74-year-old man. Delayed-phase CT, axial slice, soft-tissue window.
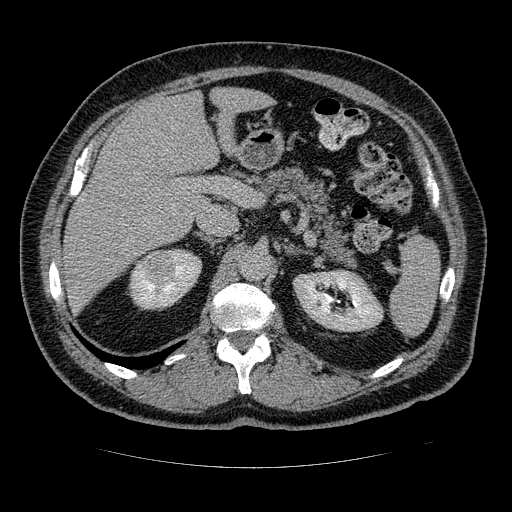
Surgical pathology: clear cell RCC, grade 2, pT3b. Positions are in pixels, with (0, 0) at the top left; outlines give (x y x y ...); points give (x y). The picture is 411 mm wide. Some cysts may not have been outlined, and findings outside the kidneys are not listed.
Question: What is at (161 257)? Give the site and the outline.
Answer: Right renal mass, 31 mm in long axis; outline (158 249 164 249 170 251 177 265 176 276 172 282 164 286 156 286 144 278 141 268 142 258 149 252).
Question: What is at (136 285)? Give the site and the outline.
Answer: Right kidney; outline (166 249 186 249 200 257 202 266 192 289 176 303 162 309 140 309 134 304 128 292 131 271 142 257 140 268 144 278 155 286 163 287 173 281 178 272 174 257).
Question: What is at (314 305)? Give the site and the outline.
Answer: Left kidney, 80 × 50 mm; outline (319 271 352 271 364 279 383 308 383 318 376 326 362 331 342 332 326 328 310 319 293 291 293 278 299 274).